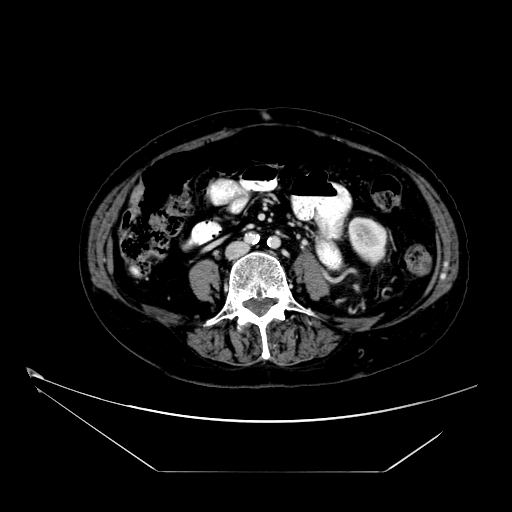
Picture 1: Axial slice of a contrast-enhanced CT, soft-tissue window.
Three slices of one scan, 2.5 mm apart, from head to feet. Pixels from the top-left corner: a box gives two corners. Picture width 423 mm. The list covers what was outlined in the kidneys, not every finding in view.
- Left kidney: 43 × 32 mm; box x1=348 y1=217 x2=387 y2=265
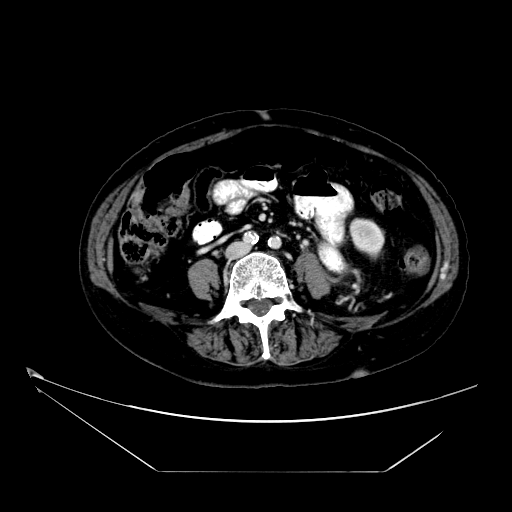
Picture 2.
- Left kidney: 37 mm in long axis; box x1=350 y1=219 x2=384 y2=258
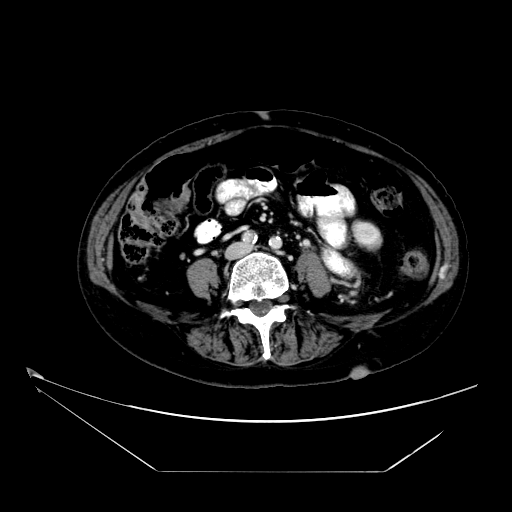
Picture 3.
- Left kidney: 31 mm in long axis; box x1=351 y1=221 x2=382 y2=251